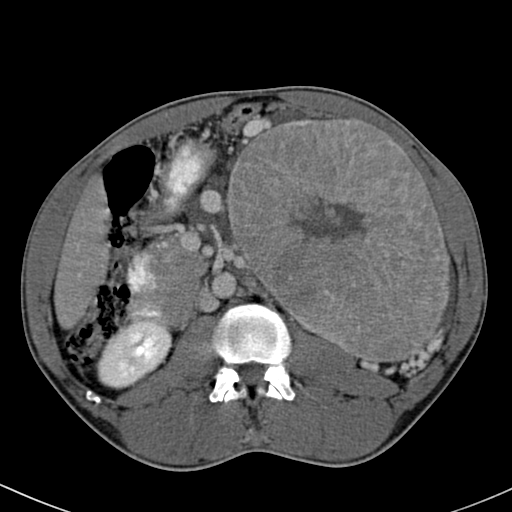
Picture 1: Axial slice of a contrast-enhanced CT, soft-tissue window (W 450, L 110).
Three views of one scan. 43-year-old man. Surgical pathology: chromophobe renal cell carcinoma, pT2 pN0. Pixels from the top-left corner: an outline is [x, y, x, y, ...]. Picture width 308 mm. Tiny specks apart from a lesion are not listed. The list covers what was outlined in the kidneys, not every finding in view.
The picture shows the right kidney, 53 × 33 mm, averaging 215 HU; outline [140, 320, 154, 320, 171, 332, 172, 344, 165, 360, 145, 377, 129, 387, 119, 389, 106, 387, 98, 380, 97, 360, 107, 340, 117, 329]. The picture shows the region outlined for the tumor in the left kidney, outline [352, 120, 364, 123, 382, 133, 394, 146, 388, 150, 376, 146, 369, 148, 367, 155, 372, 160, 369, 163, 369, 171, 373, 178, 379, 174, 394, 175, 395, 165, 399, 154, 407, 159, 412, 169, 410, 183, 422, 187, 427, 192, 438, 218, 450, 261, 449, 296, 441, 322, 433, 339, 412, 357, 399, 362, 371, 362, 345, 352, 338, 345, 304, 329, 249, 268, 246, 259, 232, 235, 227, 197, 229, 177, 238, 154, 255, 137, 285, 122].
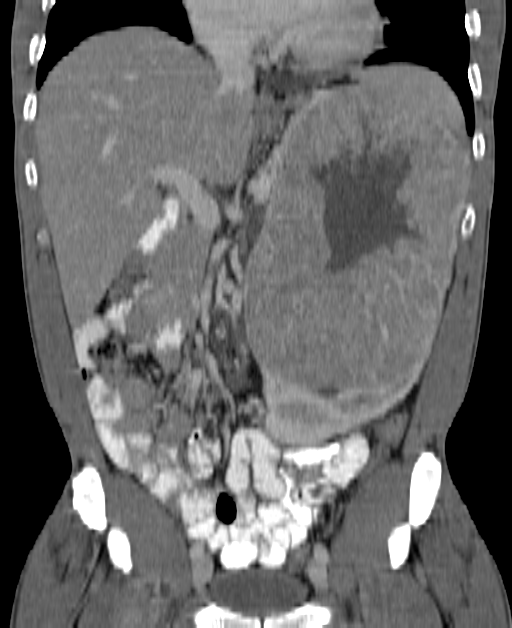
Picture 2: Coronal reformat of a contrast-enhanced CT, soft-tissue window (W 450, L 110).
The picture shows the left kidney, mean 135 HU; outline [265, 374, 285, 384, 296, 384, 319, 394, 328, 389, 335, 393, 341, 389, 390, 389, 411, 379, 417, 380, 402, 402, 382, 417, 320, 443, 281, 443, 270, 437, 264, 426, 267, 406, 263, 376]. The region outlined for the tumor in the left kidney is seen; outline [332, 85, 361, 85, 387, 99, 407, 105, 411, 109, 420, 110, 441, 121, 457, 137, 463, 141, 470, 161, 470, 177, 463, 208, 456, 226, 456, 248, 451, 265, 449, 287, 444, 295, 443, 306, 432, 347, 418, 377, 405, 383, 397, 383, 390, 388, 341, 388, 335, 392, 328, 388, 319, 393, 311, 388, 300, 387, 296, 383, 286, 383, 279, 379, 272, 378, 262, 371, 249, 347, 245, 332, 244, 271, 255, 240, 265, 222, 265, 211, 272, 192, 270, 187, 270, 171, 272, 160, 282, 142, 288, 120, 294, 110, 306, 103, 317, 91, 328, 89].
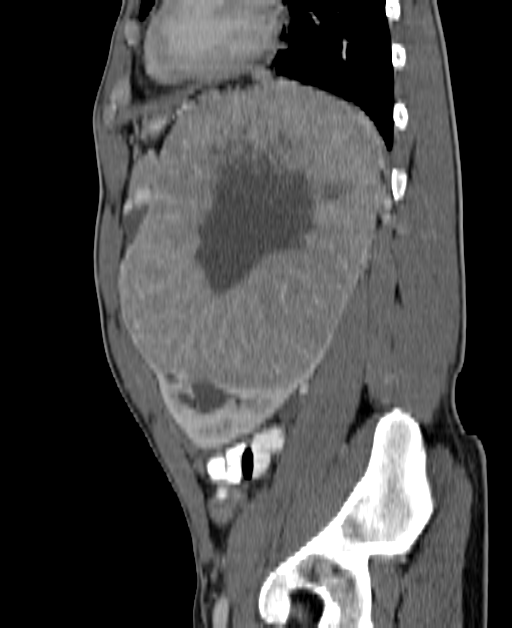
Picture 3: Sagittal reformat of a contrast-enhanced CT, soft-tissue window (W 450, L 110).
Left kidney: outline [163, 375, 171, 384, 192, 385, 201, 403, 203, 401, 204, 395, 211, 390, 213, 391, 220, 385, 227, 389, 292, 390, 273, 417, 253, 432, 219, 448, 201, 448, 191, 442, 174, 422, 163, 401, 157, 376]. Region outlined for the tumor in the left kidney: outline [272, 80, 295, 80, 299, 84, 324, 90, 355, 106, 372, 120, 383, 141, 382, 182, 387, 198, 382, 212, 375, 220, 367, 267, 360, 276, 340, 315, 326, 352, 309, 377, 291, 388, 227, 388, 219, 384, 213, 391, 211, 390, 204, 395, 203, 401, 200, 402, 192, 385, 171, 383, 163, 375, 153, 372, 132, 342, 121, 312, 123, 260, 156, 198, 153, 187, 159, 168, 159, 155, 169, 131, 182, 111, 219, 90, 242, 90, 250, 85, 265, 85].